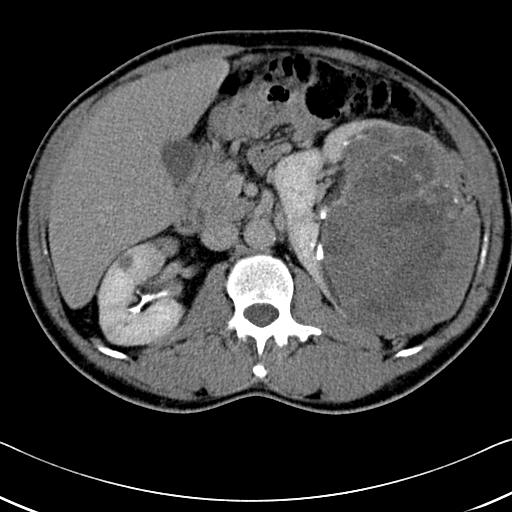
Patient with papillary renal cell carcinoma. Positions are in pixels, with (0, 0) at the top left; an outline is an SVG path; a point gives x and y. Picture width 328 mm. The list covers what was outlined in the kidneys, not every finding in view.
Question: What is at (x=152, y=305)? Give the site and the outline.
Answer: Right kidney, 7.0 cm in long axis, averaging 125 HU; outline M150 241L160 255L166 257L165 263L178 262L184 269V275L171 273L152 276L143 285L149 290L164 289L175 294L180 288V280L182 289L177 299L183 305L184 314L170 334L156 342L141 345L111 343L99 323V286L113 261L116 260L118 267L124 272L131 267L133 257L124 252L125 250Z.
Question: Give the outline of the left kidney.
Answer: Outline M353 124L351 134L343 146L337 182L328 188L324 195L327 196L335 187L336 193L328 205L319 233L320 268L326 288L325 292L304 269L290 246L286 219L273 183V172L276 164L283 156L310 147L321 146L330 133Z.
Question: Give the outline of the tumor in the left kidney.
Answer: Outline M376 119L415 126L437 137L455 152L461 164V191L474 205L480 222L477 256L459 307L448 320L409 336L385 337L346 319L330 296L321 269V224L336 196L344 146L352 134L353 125L362 120Z, 14.2 cm in long axis, mean 45 HU.
Delayed-phase CT, axial slice, soft-tissue window (W 300, L 70).